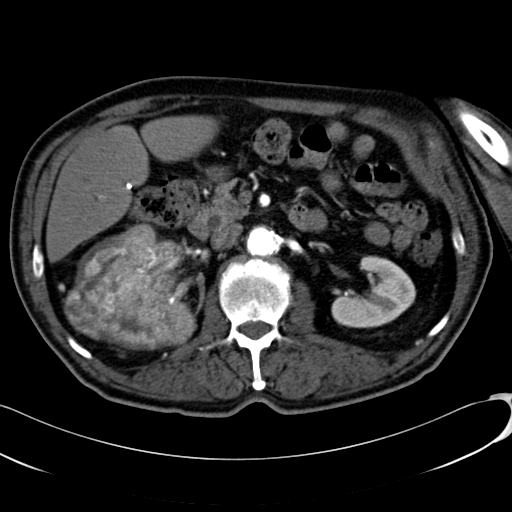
Axial slice of an arterial-phase CT, soft-tissue window.
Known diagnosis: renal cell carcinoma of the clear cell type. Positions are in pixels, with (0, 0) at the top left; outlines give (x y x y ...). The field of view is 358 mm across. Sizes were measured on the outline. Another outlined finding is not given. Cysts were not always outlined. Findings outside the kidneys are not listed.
The picture shows a right renal mass, 95 × 90 mm; outline (133 225 151 225 158 236 179 243 183 250 179 277 186 290 183 299 193 315 195 325 187 341 156 349 128 349 114 342 94 339 75 330 64 312 64 299 75 284 78 263 96 243). Left kidney: 62 mm in long axis; outline (372 255 386 258 407 273 414 285 415 296 411 306 392 321 378 326 354 327 340 324 332 316 331 305 339 290 351 288 362 295 370 287 365 273 359 268 361 257).